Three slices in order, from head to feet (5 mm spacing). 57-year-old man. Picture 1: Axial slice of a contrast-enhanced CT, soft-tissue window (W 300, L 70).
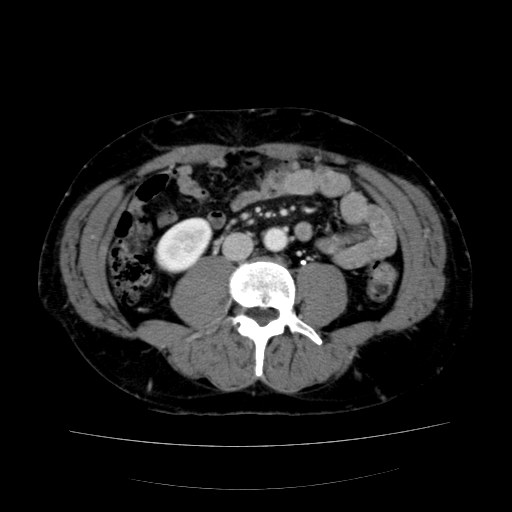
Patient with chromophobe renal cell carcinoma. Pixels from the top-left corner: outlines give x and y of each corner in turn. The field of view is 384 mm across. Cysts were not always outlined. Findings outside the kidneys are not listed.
Right kidney: 50 × 32 mm, averaging 170 HU; <outline>192 217 207 220 212 230 210 242 204 253 184 271 172 273 158 267 154 258 155 248 161 235 169 227</outline>.
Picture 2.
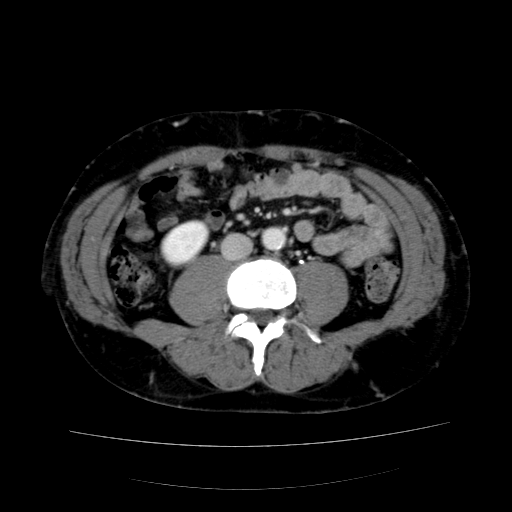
The right kidney is seen (42 mm in long axis, averaging 175 HU); <outline>199 220 203 222 209 234 208 240 201 252 182 266 176 267 165 263 160 253 160 245 166 232 185 221</outline>.
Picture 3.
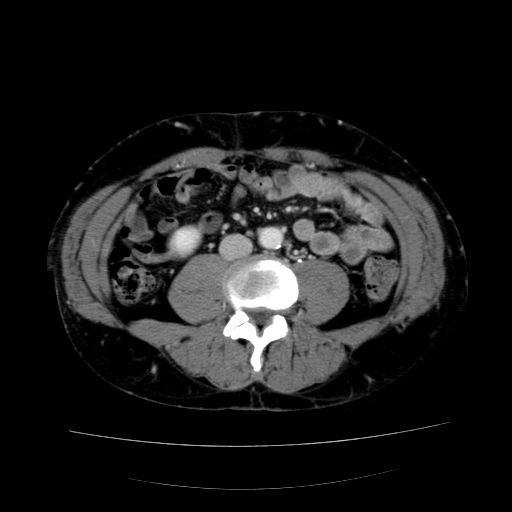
The picture shows the right kidney, 30 × 23 mm; <outline>195 224 203 233 200 245 192 255 184 259 176 259 173 254 167 250 166 244 169 236 175 230 183 225</outline>.